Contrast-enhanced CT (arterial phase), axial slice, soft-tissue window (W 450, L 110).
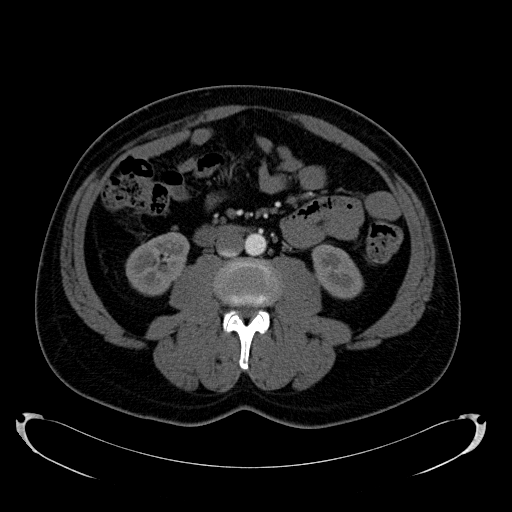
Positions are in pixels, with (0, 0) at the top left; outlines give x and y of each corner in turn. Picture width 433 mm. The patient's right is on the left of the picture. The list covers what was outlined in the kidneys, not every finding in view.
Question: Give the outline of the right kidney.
Answer: <outline>177 232 183 234 189 243 183 270 168 289 160 294 147 295 131 286 126 274 126 264 130 253 141 244 161 234</outline>, 62 × 44 mm.
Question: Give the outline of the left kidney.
Answer: <outline>329 244 347 252 363 279 364 285 362 291 352 298 343 299 335 297 321 286 316 277 311 257 313 247</outline>, 55 × 36 mm.